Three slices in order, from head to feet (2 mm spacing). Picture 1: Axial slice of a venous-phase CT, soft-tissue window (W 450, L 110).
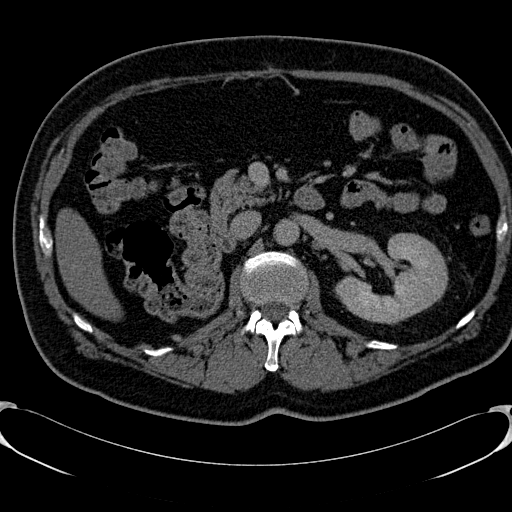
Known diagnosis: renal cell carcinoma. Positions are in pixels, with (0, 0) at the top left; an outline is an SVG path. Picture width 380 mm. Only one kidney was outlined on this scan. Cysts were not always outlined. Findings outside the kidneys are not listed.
The picture shows the left kidney, averaging 115 HU; outline M409 232L428 239L444 258L448 276L443 295L433 305L395 323H386L360 317L349 311L336 295L334 287L350 274L361 278L354 271L357 266L365 273L364 280L371 285L373 292L381 295L392 294V282L383 268L378 263L372 266L367 262L372 260L373 256L379 251L386 254L388 240L393 234Z.
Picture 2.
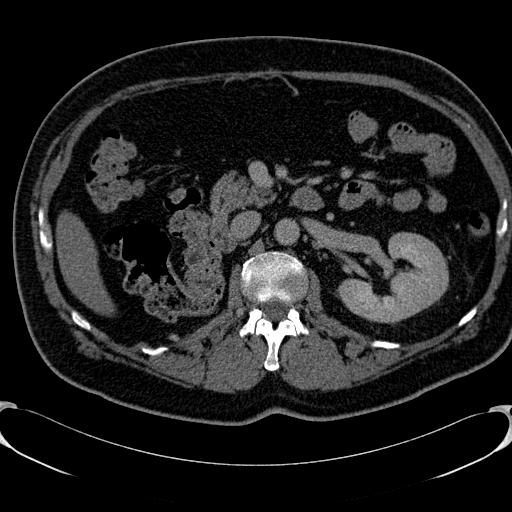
The left kidney is seen (averaging 115 HU); outline M397 232L422 235L440 250L448 269L447 289L437 302L392 323L370 320L350 310L339 296L338 288L346 279L367 280L354 271L359 267L370 276L375 293H389V280L383 278V269L373 258L381 251L389 256L388 240Z.
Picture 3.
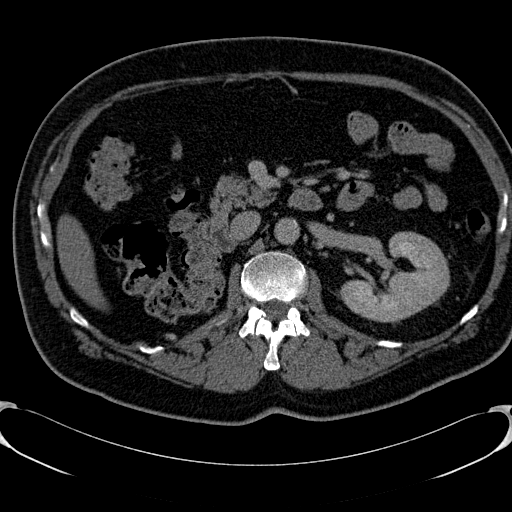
The picture shows the left kidney, 84 mm in long axis, about 115 HU; outline M410 231L432 240L447 261L450 278L447 290L435 303L396 322H384L353 312L340 296L339 291L345 281L364 279L356 271L360 268L373 277L378 289L384 290L380 279L383 270L374 258L381 250L390 258L388 244L392 234Z.